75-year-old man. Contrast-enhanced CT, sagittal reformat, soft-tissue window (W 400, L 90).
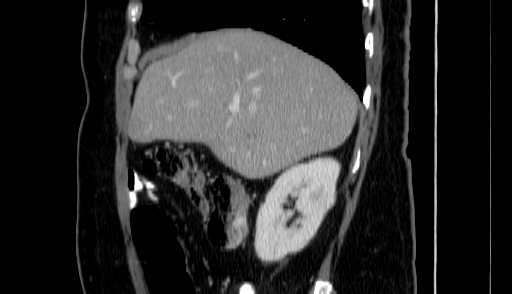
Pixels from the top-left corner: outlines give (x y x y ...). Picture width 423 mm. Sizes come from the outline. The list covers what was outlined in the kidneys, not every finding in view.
| Finding | Details | Position |
|---|---|---|
| Right kidney | 10.6 cm in long axis | outline (322 155 336 158 340 165 336 195 330 190 320 192 317 204 329 210 315 235 296 253 272 263 263 262 254 250 255 222 265 194 283 170 301 161) |
| Right renal mass | 1.7 × 1.5 cm | outline (321 191 331 191 336 197 334 205 330 208 322 208 318 204 317 198) |
Tissue diagnosis of the right renal mass: clear cell renal cell carcinoma.